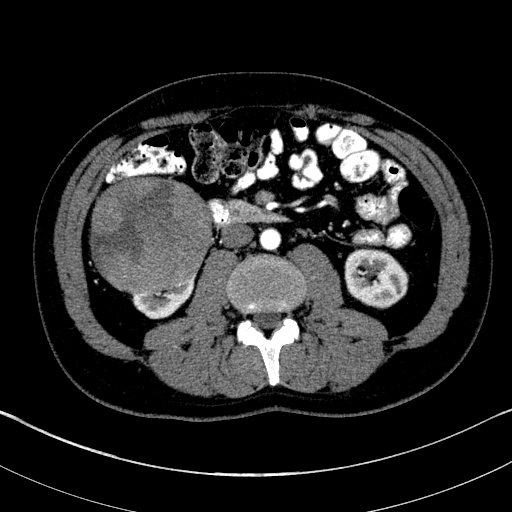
Axial slice of an arterial-phase CT, soft-tissue window.
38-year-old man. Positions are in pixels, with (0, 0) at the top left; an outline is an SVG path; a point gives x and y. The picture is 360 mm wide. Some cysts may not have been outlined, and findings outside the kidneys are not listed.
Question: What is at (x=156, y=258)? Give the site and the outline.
Answer: Tumor in the right kidney, 9.0 × 8.6 cm; outline M155 177L186 184L203 198L211 222V243L196 273L172 289L131 293L114 287L97 270L92 258L91 224L97 197L113 184L128 179Z.
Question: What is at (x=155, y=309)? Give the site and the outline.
Answer: Right kidney; outline M195 275L189 298L169 316L149 318L133 304L132 293L172 290Z.
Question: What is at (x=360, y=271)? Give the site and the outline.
Answer: Left kidney, 4.8 × 3.8 cm; outline M358 250H373L394 258L407 279L402 298L388 306L380 307L354 297L344 276L348 256Z.
Tissue diagnosis of the tumor in the right kidney: chromophobe RCC.